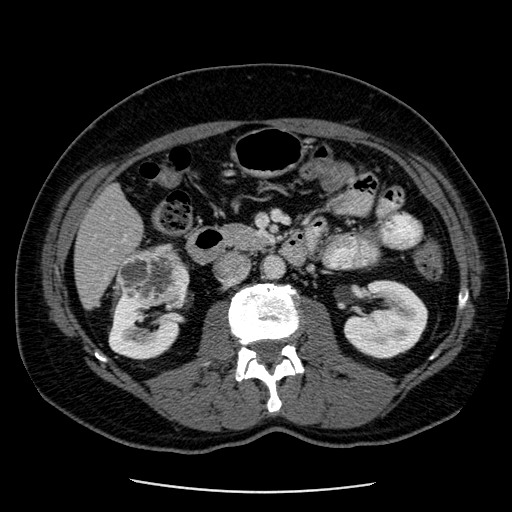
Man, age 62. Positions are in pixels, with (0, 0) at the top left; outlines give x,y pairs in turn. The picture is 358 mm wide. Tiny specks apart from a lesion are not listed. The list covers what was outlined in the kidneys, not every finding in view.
The right kidney is seen; outline (187,287,186,305,178,310,183,321,178,325,178,335,170,348,145,359,124,356,110,349,108,335,120,296,133,307,148,309,146,313,163,313,164,304,179,298). The picture shows a right renal mass, 5.2 × 4.2 cm; outline (171,245,188,271,185,291,168,303,148,308,131,306,120,296,116,283,117,272,124,257,137,250). The picture shows the left kidney, 6.1 × 5.5 cm; outline (387,280,410,288,423,302,427,311,427,319,421,336,409,350,381,358,357,350,345,337,344,325,349,316,355,314,355,308,368,314,383,307,382,299,372,297,368,291,368,286,373,281).
Tissue diagnosis of the right renal mass: renal cell carcinoma of the clear cell type.
Contrast-enhanced CT, axial slice, soft-tissue window.